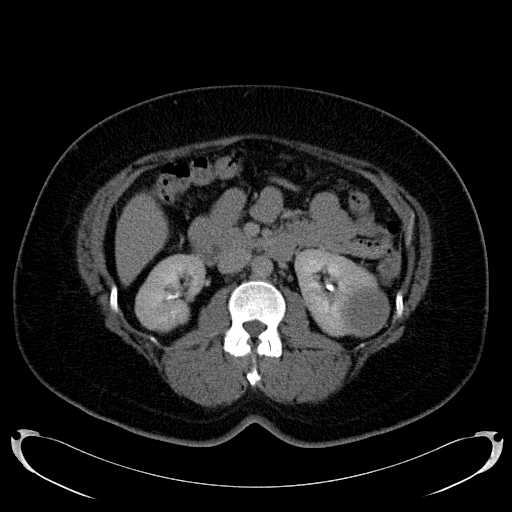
Picture 1: Contrast-enhanced CT, axial slice, soft-tissue window (W 400, L 90).
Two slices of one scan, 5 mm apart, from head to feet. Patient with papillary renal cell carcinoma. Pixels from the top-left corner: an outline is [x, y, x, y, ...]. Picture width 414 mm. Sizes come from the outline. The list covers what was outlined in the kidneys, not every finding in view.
- Right kidney: 72 × 48 mm, averaging 110 HU; outline [182, 253, 197, 256, 205, 267, 205, 281, 194, 300, 188, 303, 190, 315, 186, 324, 164, 333, 143, 326, 135, 314, 135, 296, 150, 271, 160, 261, 173, 254]
- Left kidney: about 120 HU; outline [318, 249, 339, 254, 364, 266, 376, 277, 377, 286, 362, 284, 352, 288, 340, 308, 343, 325, 352, 335, 329, 336, 314, 321, 301, 296, 294, 267, 296, 254, 300, 250]
- Mass in the left kidney: 44 mm in long axis, about 55 HU; outline [362, 285, 378, 287, 386, 294, 390, 307, 386, 322, 375, 333, 367, 337, 355, 336, 344, 325, 340, 315, 340, 308, 353, 288]
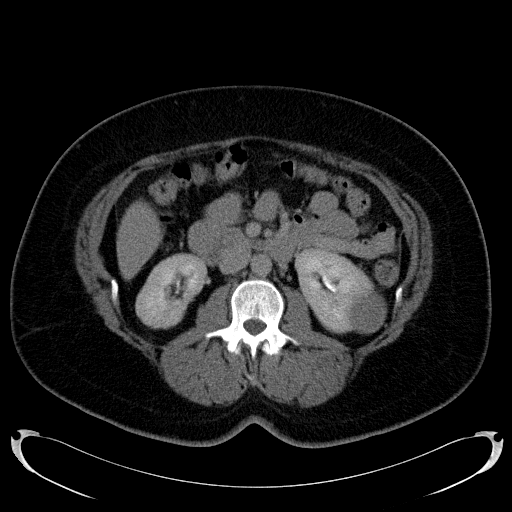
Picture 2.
- Right kidney: 71 × 42 mm, averaging 110 HU; outline [181, 252, 201, 258, 206, 265, 208, 277, 198, 295, 189, 303, 181, 322, 167, 328, 153, 328, 144, 325, 135, 313, 135, 300, 153, 266]
- Left kidney: 78 × 55 mm, about 125 HU; outline [313, 248, 338, 253, 362, 268, 372, 280, 374, 290, 353, 296, 347, 310, 346, 317, 353, 330, 340, 334, 330, 332, 314, 315, 301, 292, 294, 265, 295, 256, 301, 250]
- Edge of the mass in the left kidney: 37 mm in long axis; outline [370, 291, 375, 291, 381, 295, 386, 303, 385, 318, 382, 325, 377, 330, 370, 333, 359, 333, 354, 331, 350, 325, 347, 316, 347, 310, 353, 296]